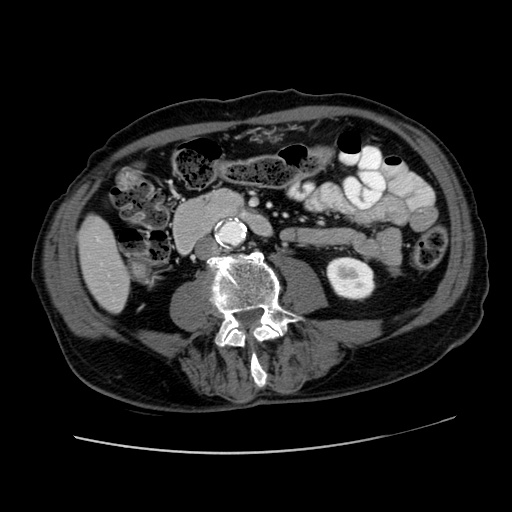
Picture 1: Contrast-enhanced CT, axial slice, soft-tissue window.
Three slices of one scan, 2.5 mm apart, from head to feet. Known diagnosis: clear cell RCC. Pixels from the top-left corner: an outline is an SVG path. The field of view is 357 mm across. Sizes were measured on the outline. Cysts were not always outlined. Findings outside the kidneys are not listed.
- Left kidney: 3.6 × 2.9 cm; outline M348 257L366 263L373 275L374 286L371 293L366 297L355 299L337 294L327 274L329 262L337 258Z
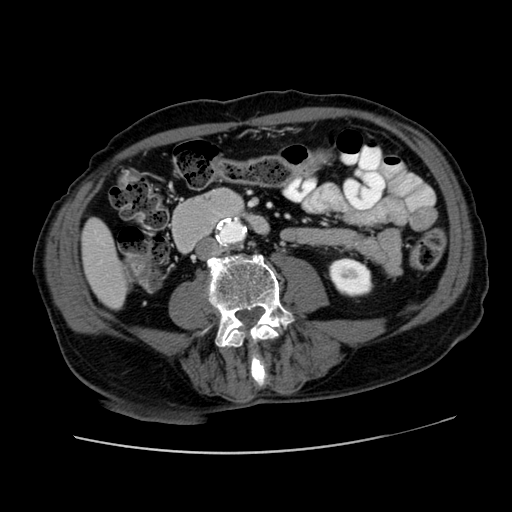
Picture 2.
- Left kidney: 3.4 cm in long axis; outline M346 258L358 261L369 270L372 286L369 292L364 295L351 296L339 292L330 278L329 269L331 262Z
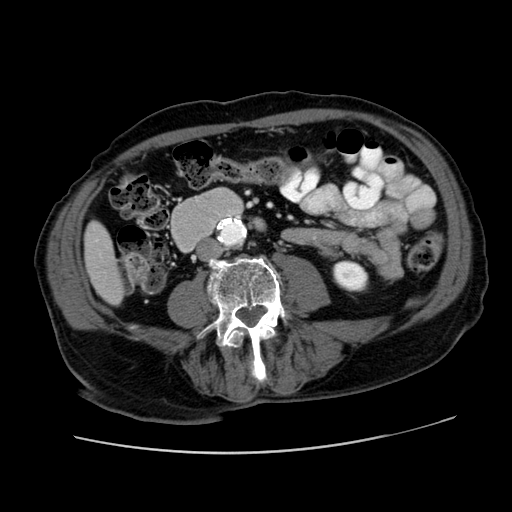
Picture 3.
- Left kidney: 2.6 cm in long axis; outline M339 263H354L365 272L367 277L366 286L364 289L359 290H351L343 287L336 281V277L334 276V268Z